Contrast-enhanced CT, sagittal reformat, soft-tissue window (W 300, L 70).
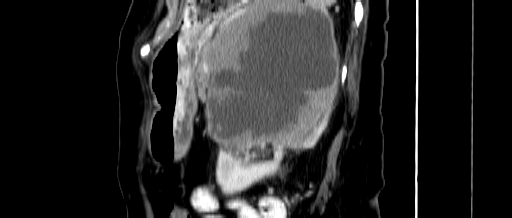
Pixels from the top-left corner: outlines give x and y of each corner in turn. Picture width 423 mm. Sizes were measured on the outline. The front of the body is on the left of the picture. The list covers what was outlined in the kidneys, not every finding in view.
The left kidney (part 1 of 2) is seen (64 × 39 mm); <outline>222 148 228 151 246 151 250 148 286 149 279 169 242 190 226 193 216 180 217 158</outline>. The left kidney (part 2 of 2) is seen; <outline>325 115 328 115 329 119 327 126 313 147 304 147 309 134 316 127 320 119</outline>. The region outlined for the mass in the left kidney is seen; <outline>275 3 306 3 327 9 333 21 333 35 338 48 338 86 331 112 320 118 301 150 250 147 246 150 228 150 214 141 206 129 201 56 203 45 210 41 220 24 253 6 270 6</outline>.
Pathology of the mass in the left kidney: clear cell renal cell carcinoma.